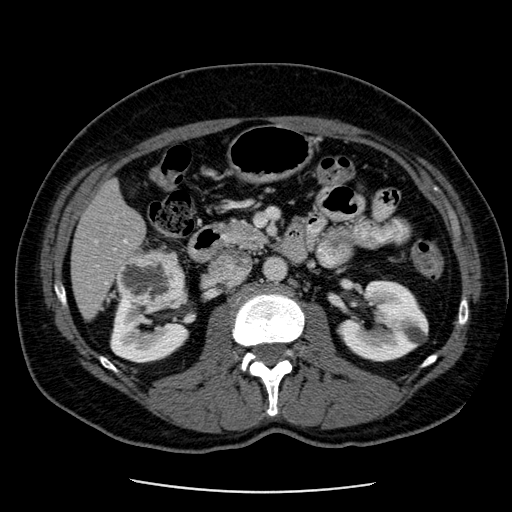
Picture 1: Contrast-enhanced CT, axial slice, soft-tissue window (W 450, L 110).
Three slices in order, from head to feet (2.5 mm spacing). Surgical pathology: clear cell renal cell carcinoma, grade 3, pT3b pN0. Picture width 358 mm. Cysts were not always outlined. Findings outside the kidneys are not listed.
The picture shows the right kidney. A mass in the right kidney is seen (50 × 44 mm). The picture shows the left kidney, 64 × 56 mm. The picture shows a left renal cyst, 19 × 13 mm.
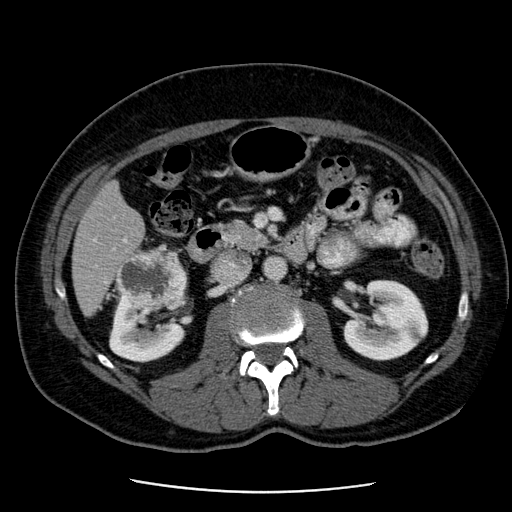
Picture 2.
The right kidney is seen. A mass in the right kidney is seen (50 × 42 mm). The picture shows the left kidney, 60 × 56 mm. The outer part of the left renal cyst is seen (11 × 6 mm).
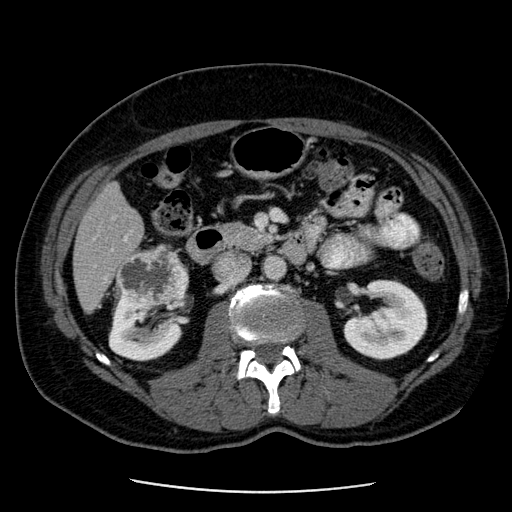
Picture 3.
The right kidney is seen. Mass in the right kidney: 52 mm in long axis. Left kidney: 60 mm in long axis.